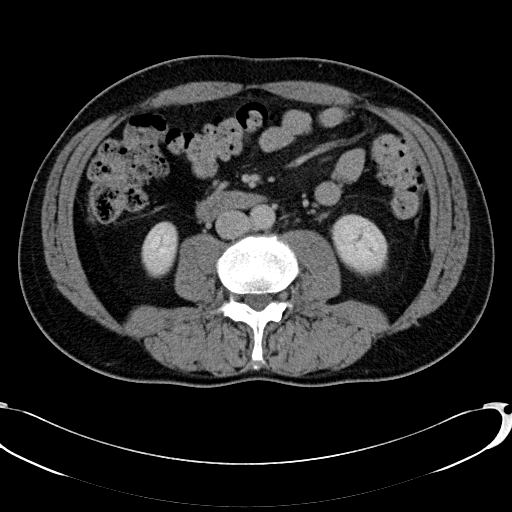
Picture 1: Axial slice of a contrast-enhanced CT (delayed phase), soft-tissue window.
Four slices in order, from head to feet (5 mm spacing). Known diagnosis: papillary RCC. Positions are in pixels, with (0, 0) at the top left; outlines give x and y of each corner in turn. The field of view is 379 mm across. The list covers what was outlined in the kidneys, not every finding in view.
- Right kidney: 4.4 × 2.6 cm; <outline>166 221 172 223 176 228 178 238 177 249 170 271 160 278 154 278 149 277 144 269 141 259 141 248 150 228 159 222</outline>
- Left kidney: 5.2 × 3.8 cm; <outline>345 214 355 214 376 224 387 244 385 270 379 274 366 277 345 266 335 252 330 234 332 225 338 217</outline>
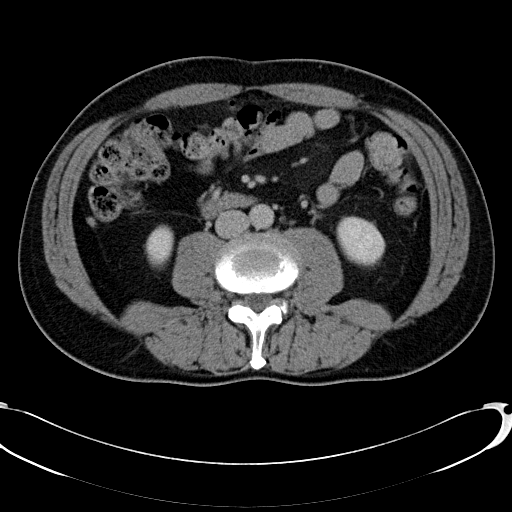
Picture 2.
- Right kidney: 3.3 × 2.1 cm; <outline>162 224 171 229 173 233 173 243 171 253 166 263 161 267 151 266 145 252 145 244 150 232 157 226</outline>
- Left kidney: 4.3 cm in long axis; <outline>356 216 374 223 385 244 382 256 377 263 372 266 359 265 349 260 343 255 335 232 336 226 341 217</outline>
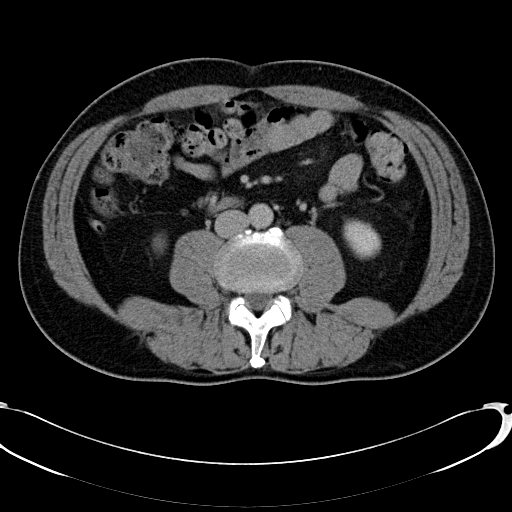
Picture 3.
- Right kidney: 1.3 cm in long axis; <outline>160 234 164 239 165 243 165 245 160 251 154 250 152 244 153 238 156 235</outline>
- Left kidney: 3.5 × 2.3 cm; <outline>348 219 356 219 371 224 380 237 381 246 379 252 374 256 367 258 360 258 353 253 345 242 342 235 342 228 345 220</outline>
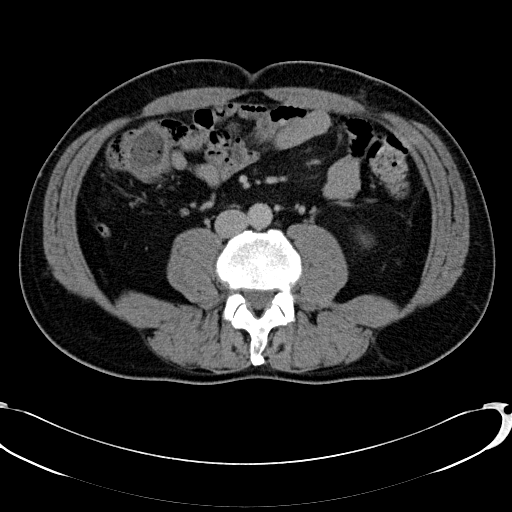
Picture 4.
- Left kidney: <outline>358 230 360 230 363 234 370 235 373 240 369 246 364 246 360 242 357 236</outline>